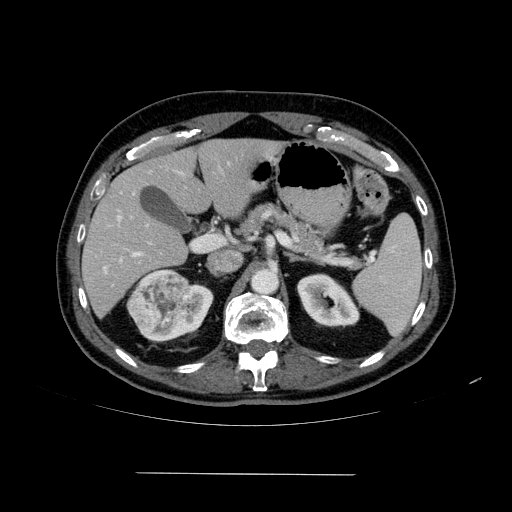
Picture 1: Contrast-enhanced CT, axial slice, soft-tissue window (W 400, L 90).
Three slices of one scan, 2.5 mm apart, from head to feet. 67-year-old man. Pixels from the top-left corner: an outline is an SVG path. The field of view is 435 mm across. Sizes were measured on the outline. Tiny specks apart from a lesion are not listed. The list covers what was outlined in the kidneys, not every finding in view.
- Tumor in the right kidney: 58 mm in long axis, averaging 140 HU; outline M154 275H181L187 283V289L180 312L175 320L164 327L150 330L137 327L128 312L126 303L138 283Z
- Right kidney (part 1 of 2): outline M162 269L174 270L178 274H154L141 280L146 275Z
- Right kidney (part 2 of 2): outline M184 277L189 283L202 285L211 290L212 303L199 327L193 332L159 342L149 340L140 333L137 327L151 331L164 328L175 320L187 293L188 284Z
- Left kidney: 60 mm in long axis; outline M309 275L330 276L346 290L356 306L357 320L351 324L329 326L313 320L306 312L298 294V282Z
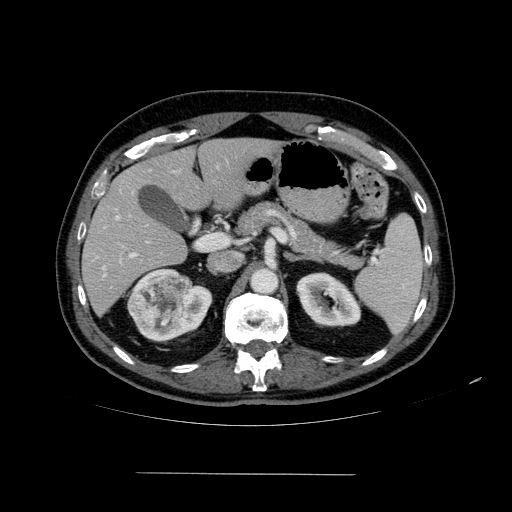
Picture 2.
- Tumor in the right kidney: 58 × 43 mm, mean 130 HU; outline M162 275L187 278L188 289L176 319L166 325L152 328L135 324L128 312L127 301L137 283Z
- Right kidney: about 180 HU; outline M170 268L187 277L193 284L207 288L212 299L199 327L159 342L142 335L135 324L152 329L166 325L176 319L182 310L189 281L182 275L163 274L134 286L149 272Z
- Left kidney: 62 mm in long axis; outline M316 273L335 277L355 298L360 311L359 320L352 324L334 326L315 322L305 312L298 297V281L305 275Z
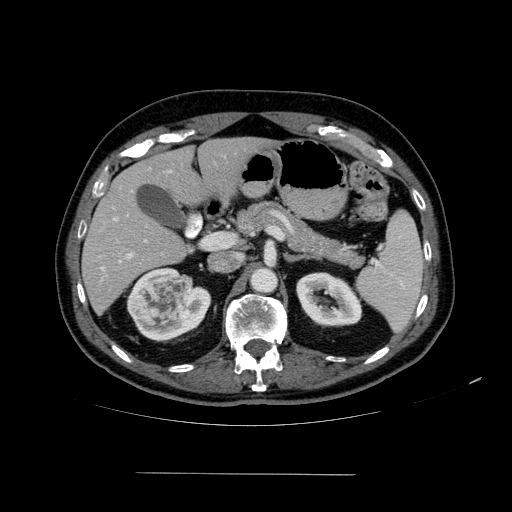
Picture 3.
- Tumor in the right kidney: 57 mm in long axis, about 130 HU; outline M159 277L186 280L187 288L182 307L175 320L160 326H150L133 320L127 310V300L134 286Z
- Right kidney: averaging 185 HU; outline M173 268L181 274L189 276L193 285L207 290L210 295V303L198 327L168 340L157 341L141 335L134 321L150 327H160L175 320L183 307V299L188 289L186 280L182 277L159 276L141 282L132 288L141 275L152 270Z
- Left kidney: 62 mm in long axis; outline M313 273H326L341 279L349 285L359 302L361 309L360 319L354 323L343 325H325L316 322L305 312L299 301L296 289L298 281L305 275Z
Tissue diagnosis of the tumor in the right kidney: clear cell renal cell carcinoma.